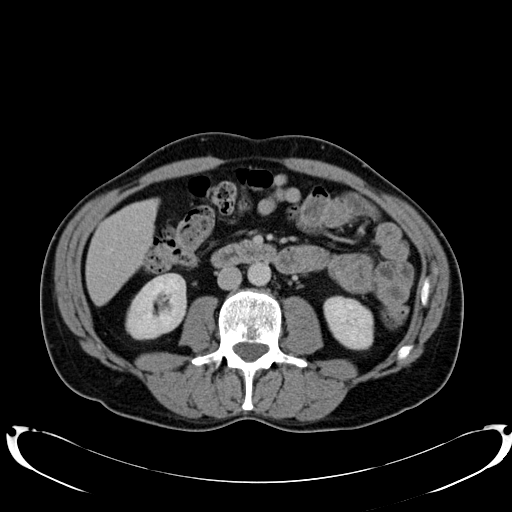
Picture 1: Contrast-enhanced CT (venous phase), axial slice, soft-tissue window.
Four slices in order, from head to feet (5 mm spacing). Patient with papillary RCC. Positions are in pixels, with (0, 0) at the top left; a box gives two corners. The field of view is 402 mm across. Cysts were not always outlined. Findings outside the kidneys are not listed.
The right kidney is seen (62 × 42 mm); box x1=125 y1=272 x2=186 y2=339. Left kidney: 51 × 36 mm; box x1=323 y1=295 x2=373 y2=350.
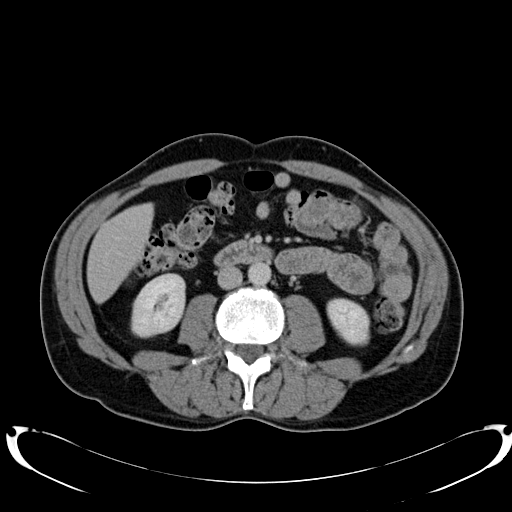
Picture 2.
The right kidney is seen (59 mm in long axis); box x1=130 y1=273 x2=185 y2=337. Left kidney: 45 × 30 mm; box x1=326 y1=297 x2=370 y2=345.
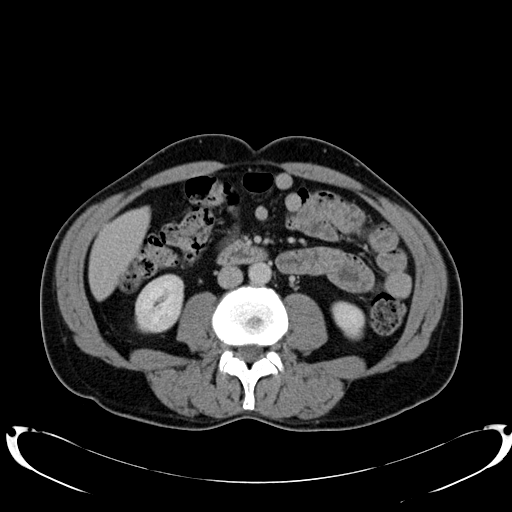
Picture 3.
The picture shows the right kidney, 54 mm in long axis; box x1=135 y1=273 x2=183 y2=333. The picture shows the left kidney, 36 mm in long axis; box x1=331 y1=300 x2=365 y2=340.
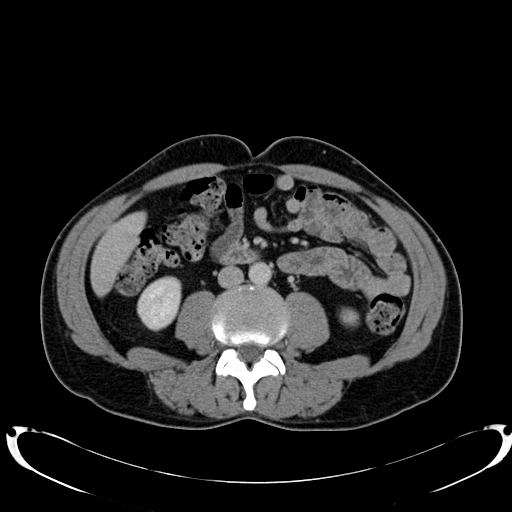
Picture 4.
The picture shows the right kidney, 47 × 33 mm; box x1=137 y1=276 x2=181 y2=330. The picture shows the left kidney, 18 × 15 mm; box x1=339 y1=308 x2=358 y2=326.